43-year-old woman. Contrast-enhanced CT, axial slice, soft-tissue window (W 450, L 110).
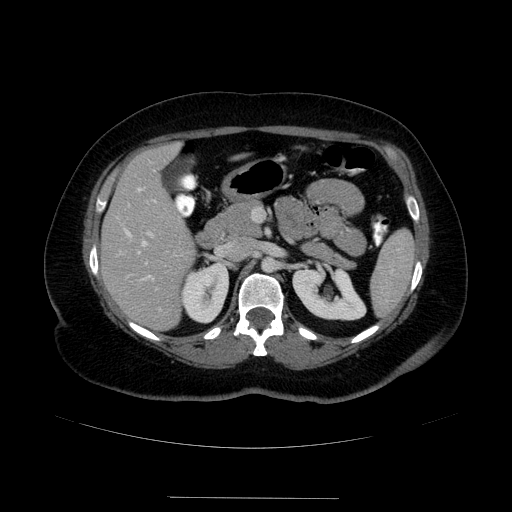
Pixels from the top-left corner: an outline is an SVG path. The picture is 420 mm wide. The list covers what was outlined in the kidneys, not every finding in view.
The picture shows the right kidney, 5.3 × 3.7 cm; outline M219 262L228 272V291L218 315L210 322L201 323L191 319L184 308L181 298L183 285L190 271Z. Left kidney: 6.8 × 4.3 cm; outline M302 269L324 270L325 277L318 287V293H324L328 285L333 297L340 293L330 272L339 269L347 272L366 307L365 314L357 319H326L313 314L294 291V272Z.